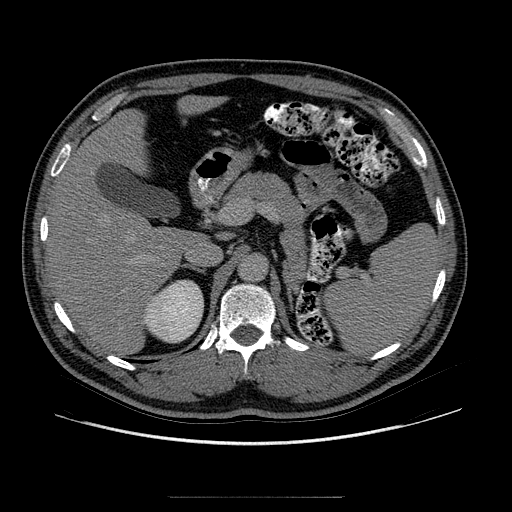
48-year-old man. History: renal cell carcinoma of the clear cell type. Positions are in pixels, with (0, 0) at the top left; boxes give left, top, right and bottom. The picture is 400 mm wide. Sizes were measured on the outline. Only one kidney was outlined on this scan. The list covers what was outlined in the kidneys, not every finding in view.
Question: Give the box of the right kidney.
Answer: <box>144 280 204 343</box>, 5.3 × 4.3 cm.
Delayed-phase CT, axial slice, soft-tissue window, mean of 5 thin slices.